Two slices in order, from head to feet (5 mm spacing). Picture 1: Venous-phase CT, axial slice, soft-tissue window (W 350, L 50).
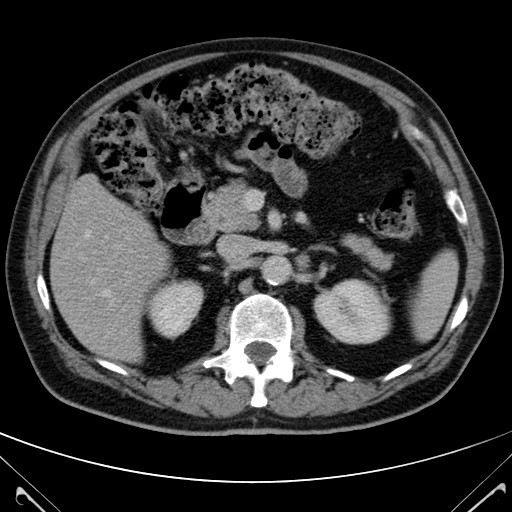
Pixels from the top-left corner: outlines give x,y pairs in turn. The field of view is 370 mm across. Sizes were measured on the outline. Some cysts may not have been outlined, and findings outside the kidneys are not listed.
- Right kidney: 47 mm in long axis, about 110 HU; outline (189,279,196,281,202,288,203,298,197,316,189,328,173,338,156,332,147,315,149,298,159,286,170,280)
- Left kidney: 60 × 48 mm, averaging 110 HU; outline (354,278,372,283,388,304,390,329,388,334,373,343,344,343,335,339,315,317,314,298,321,291,346,279)
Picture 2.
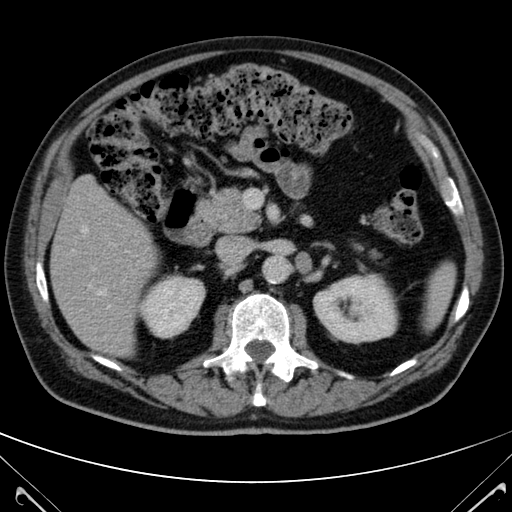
- Right kidney: 53 × 42 mm, averaging 115 HU; outline (177,273,200,279,206,293,197,316,188,329,170,338,161,338,149,332,139,315,139,303,147,287,169,274)
- Left kidney: 66 mm in long axis, mean 105 HU; outline (379,273,396,299,399,323,390,336,359,344,333,338,314,312,312,300,314,294,331,283,351,275)